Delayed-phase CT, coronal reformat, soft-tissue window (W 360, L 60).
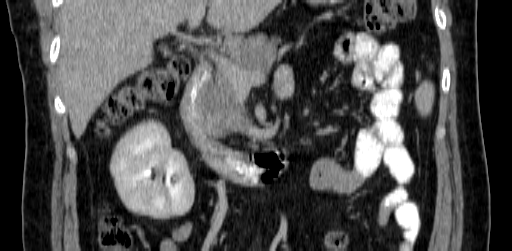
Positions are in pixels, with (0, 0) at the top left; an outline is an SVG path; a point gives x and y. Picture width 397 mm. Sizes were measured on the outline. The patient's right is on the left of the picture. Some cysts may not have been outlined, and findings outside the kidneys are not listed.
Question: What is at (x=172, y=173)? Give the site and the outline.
Answer: Right kidney, 8.1 cm in long axis, about 135 HU; outline M145 119H156L162 123L172 147L177 148L186 158L194 184L191 208L183 215L153 218L136 215L124 205L114 185L109 165L115 145L128 129Z.